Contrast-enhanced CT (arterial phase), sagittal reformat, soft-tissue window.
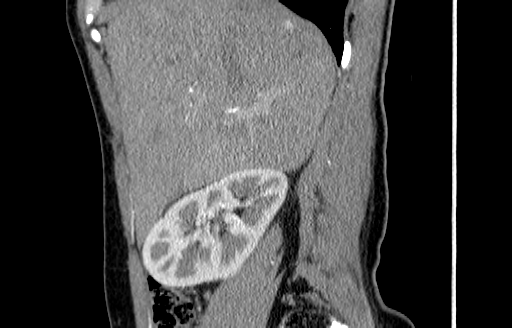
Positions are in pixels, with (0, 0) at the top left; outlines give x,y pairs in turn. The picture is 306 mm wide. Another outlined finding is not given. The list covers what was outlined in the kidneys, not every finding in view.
FINDINGS: Right kidney: 102 × 56 mm; outline (260,167,276,169,288,178,288,191,285,200,250,256,234,275,217,281,196,283,192,287,169,289,155,281,148,274,142,258,144,240,155,221,161,218,167,209,179,198,240,169).